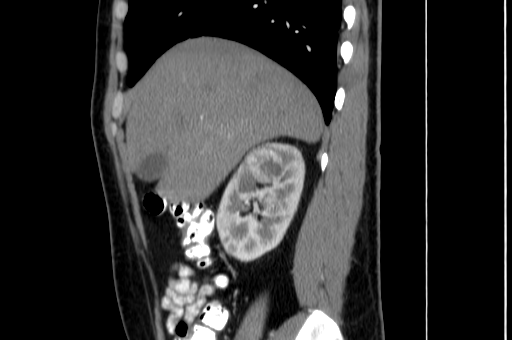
TECHNIQUE: Arterial-phase CT, sagittal reformat, soft-tissue window (W 350, L 50).
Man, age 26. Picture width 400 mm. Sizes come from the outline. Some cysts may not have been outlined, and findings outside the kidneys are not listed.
FINDINGS:
1. Right kidney.
2. The picture shows a right renal mass, 32 mm in long axis, mean 75 HU.
IMPRESSION: Tissue diagnosis of the right renal mass: clear cell renal cell carcinoma.